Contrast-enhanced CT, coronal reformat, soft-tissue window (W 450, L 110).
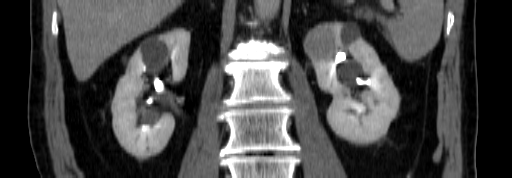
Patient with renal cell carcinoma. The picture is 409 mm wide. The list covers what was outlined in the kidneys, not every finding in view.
FINDINGS:
1. The right kidney is seen.
2. Cyst in the upper pole of the right kidney: 3.3 × 2.5 cm, mean 15 HU.
3. Mass in the upper pole of the left kidney: 4.8 × 3.1 cm, averaging 65 HU.
4. Left kidney (part 1 of 2): 1.0 × 0.6 cm.
5. The left kidney (part 2 of 2) is seen (8.7 cm in long axis).
6. The outer part of the left renal cyst is seen (1.4 × 0.7 cm).